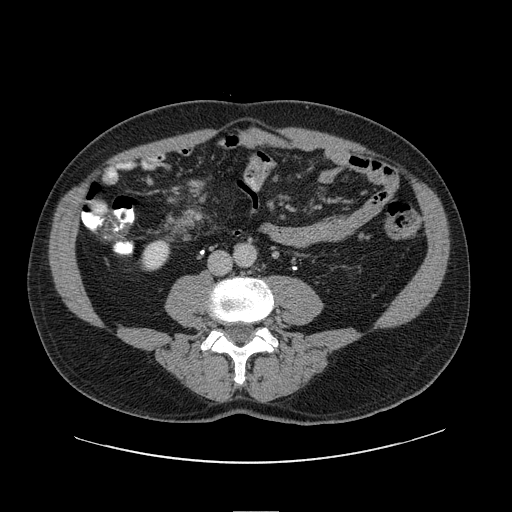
Picture 1: Axial slice of a delayed-phase CT, soft-tissue window.
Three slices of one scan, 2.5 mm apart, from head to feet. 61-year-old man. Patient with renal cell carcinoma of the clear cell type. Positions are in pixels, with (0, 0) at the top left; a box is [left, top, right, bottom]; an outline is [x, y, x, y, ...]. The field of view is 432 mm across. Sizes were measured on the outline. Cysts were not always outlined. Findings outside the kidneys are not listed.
The right kidney is seen (32 × 23 mm); outline [159, 239, 169, 244, 169, 256, 161, 267, 150, 271, 143, 270, 140, 268, 140, 259, 146, 245].
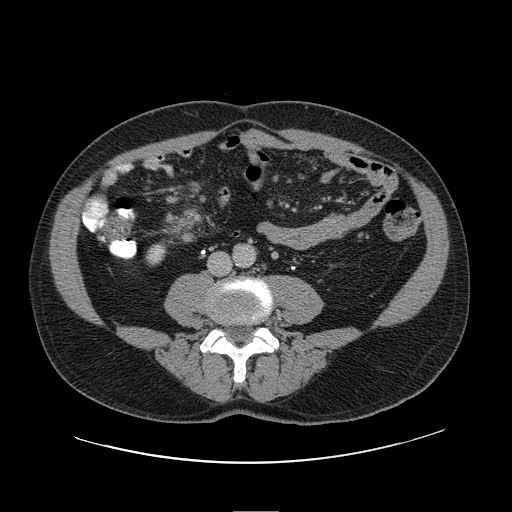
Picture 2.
The right kidney is seen (21 × 16 mm); outline [153, 244, 163, 244, 165, 248, 163, 259, 154, 265, 148, 264, 146, 258, 148, 248].
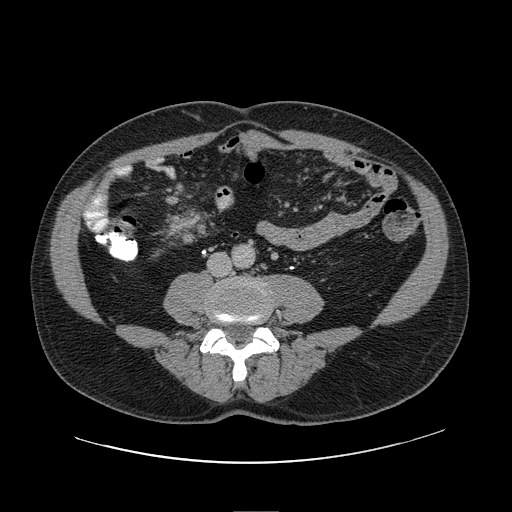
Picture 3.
The right kidney is seen (8 × 4 mm); box [152, 250, 159, 256].